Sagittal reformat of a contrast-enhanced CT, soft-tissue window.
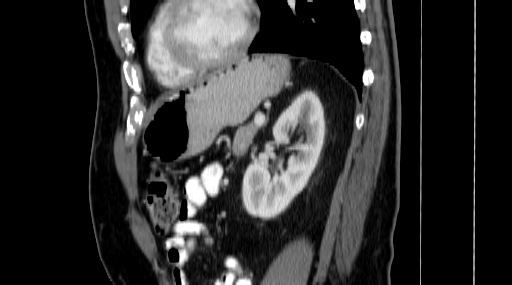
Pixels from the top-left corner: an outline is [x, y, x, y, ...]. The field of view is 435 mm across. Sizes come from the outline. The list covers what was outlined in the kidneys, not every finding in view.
FINDINGS: The left kidney is seen; outline [304, 91, 313, 91, 319, 97, 325, 124, 318, 161, 303, 189, 281, 213, 269, 219, 252, 216, 245, 208, 242, 196, 245, 170, 252, 162, 267, 165, 272, 178, 277, 171, 284, 169, 288, 158, 296, 151, 294, 146, 305, 139, 305, 132, 296, 126, 289, 133, 289, 141, 280, 143, 274, 137, 273, 127, 277, 118].